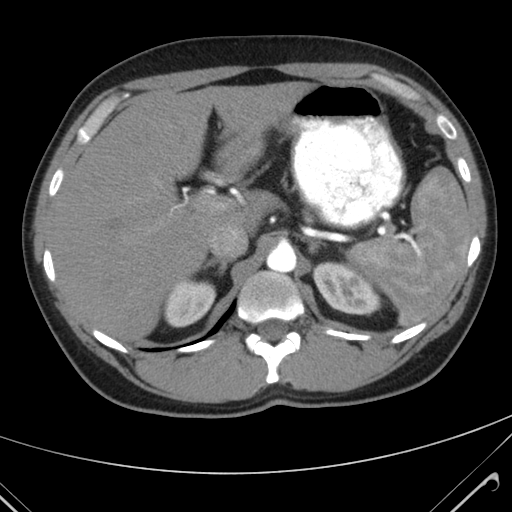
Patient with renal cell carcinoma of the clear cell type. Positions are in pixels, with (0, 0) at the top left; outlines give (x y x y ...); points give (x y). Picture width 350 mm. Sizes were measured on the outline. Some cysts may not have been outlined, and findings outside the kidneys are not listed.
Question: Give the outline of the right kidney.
Answer: Outline (184 281 203 281 213 285 215 292 214 301 202 317 182 327 175 327 167 323 165 317 165 307 168 296 175 285), 41 × 29 mm.
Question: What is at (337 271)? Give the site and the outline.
Answer: Left kidney, 52 × 29 mm; outline (326 262 346 265 370 284 380 298 379 307 367 314 352 314 332 308 318 290 314 279 315 267).
Axial slice of an arterial-phase CT, soft-tissue window (W 400, L 40), mean of 3 thin slices.